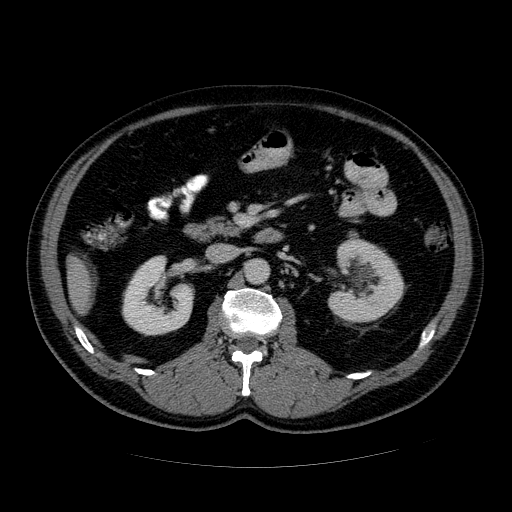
Axial slice of a venous-phase CT, soft-tissue window.
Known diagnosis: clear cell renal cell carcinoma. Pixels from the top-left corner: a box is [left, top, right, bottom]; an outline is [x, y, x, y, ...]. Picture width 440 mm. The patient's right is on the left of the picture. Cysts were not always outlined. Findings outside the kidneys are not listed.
Right kidney: 71 mm in long axis; outline [163, 255, 167, 260, 166, 270, 172, 266, 178, 273, 167, 279, 166, 287, 162, 291, 163, 303, 169, 308, 172, 307, 169, 292, 174, 285, 183, 282, 192, 285, 194, 289, 192, 310, 188, 321, 179, 328, 162, 334, 145, 335, 134, 330, 123, 318, 121, 312, 123, 293, 134, 271, 149, 258]. Left kidney (part 1 of 2): 6 × 5 mm; box [332, 270, 338, 276]. Left kidney (part 2 of 2): 74 mm in long axis; outline [359, 238, 377, 245, 394, 259, 404, 286, 401, 299, 385, 314, 366, 322, 351, 322, 333, 314, 327, 300, 331, 292, 338, 288, 333, 284, 341, 283, 348, 288, 352, 284, 341, 274, 337, 264, 338, 246, 347, 239, 354, 241]. The outer part of the tumor in the left kidney (part 1 of 2) is seen (11 × 10 mm); box [347, 230, 358, 240]. The picture shows the outer part of the tumor in the left kidney (part 2 of 2), 7 × 3 mm; box [354, 261, 357, 268].